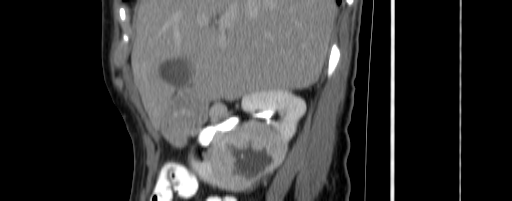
Sagittal reformat of a contrast-enhanced CT, soft-tissue window (W 450, L 110).
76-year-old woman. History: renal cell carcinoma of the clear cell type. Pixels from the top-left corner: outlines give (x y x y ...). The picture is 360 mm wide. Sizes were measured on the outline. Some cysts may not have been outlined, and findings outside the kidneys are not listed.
The right kidney (part 1 of 3) is seen; outline (228 130 229 132 211 144 205 159 210 176 220 189 199 181 187 165 187 157 197 139 209 141 213 135). The picture shows the right kidney (part 2 of 3), 1.1 × 0.9 cm; outline (237 115 239 116 242 123 231 129 230 124 232 116). Right kidney (part 3 of 3): outline (261 90 287 90 303 98 305 112 288 144 281 133 267 124 252 119 245 121 247 115 237 108 245 94). The picture shows a tumor in the right kidney, 5.9 × 4.4 cm, about 110 HU; outline (243 122 261 122 281 133 287 144 283 161 266 181 260 182 249 191 227 191 210 176 206 159 211 145).